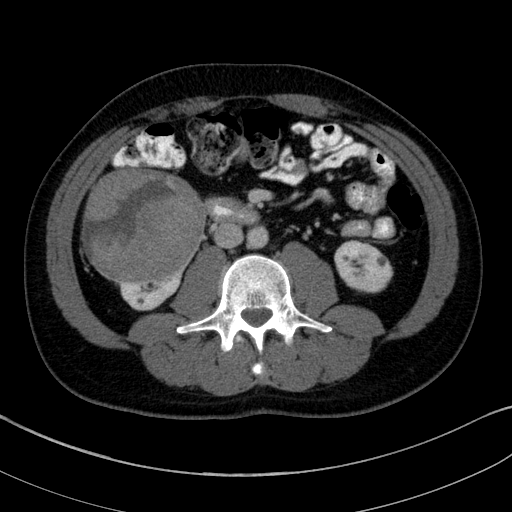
Picture 1: Venous-phase CT, axial slice, soft-tissue window, mean of 3 thin slices.
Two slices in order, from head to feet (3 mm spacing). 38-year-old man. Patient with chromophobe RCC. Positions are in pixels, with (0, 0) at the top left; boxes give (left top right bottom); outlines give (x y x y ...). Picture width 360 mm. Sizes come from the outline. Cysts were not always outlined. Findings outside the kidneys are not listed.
[{"finding": "right renal cyst", "details": "6 × 4 mm", "box": "(136 298 143 303)"}, {"finding": "right renal mass", "details": "91 × 86 mm", "outline": "(125 168 140 168 172 174 189 183 201 200 206 217 203 238 186 266 161 282 115 283 94 268 83 251 81 232 88 194 102 176)"}, {"finding": "right kidney", "outline": "(187 264 175 293 153 309 134 309 120 295 117 284 161 283)"}, {"finding": "left kidney", "details": "44 × 34 mm", "outline": "(355 240 377 248 387 258 393 271 386 287 377 292 367 292 347 286 339 275 334 259 340 244)"}, {"finding": "left renal cyst (no. 1)", "details": "8 × 6 mm", "box": "(376 257 385 266)"}]
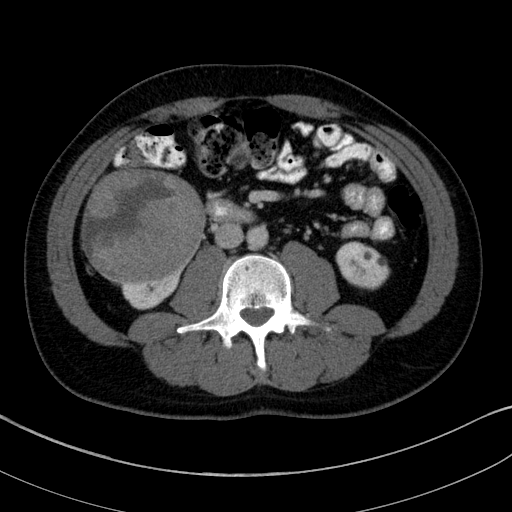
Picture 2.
[{"finding": "right renal mass", "details": "91 mm in long axis", "outline": "(132 168 158 171 186 181 201 200 205 222 203 237 186 266 161 281 139 284 116 284 91 266 81 246 81 227 88 197 102 176)"}, {"finding": "right kidney", "outline": "(183 268 174 291 151 308 139 309 130 306 118 285 161 282)"}, {"finding": "left kidney", "details": "40 × 30 mm", "outline": "(358 242 378 251 381 255 376 259 376 262 381 267 387 263 389 271 385 282 373 289 358 287 348 282 341 274 336 260 336 254 342 244)"}, {"finding": "left renal cyst (no. 2)", "details": "6 × 6 mm", "box": "(364 252 371 259)"}, {"finding": "left renal cyst (no. 1)", "details": "8 mm in long axis", "box": "(376 256 386 266)"}]